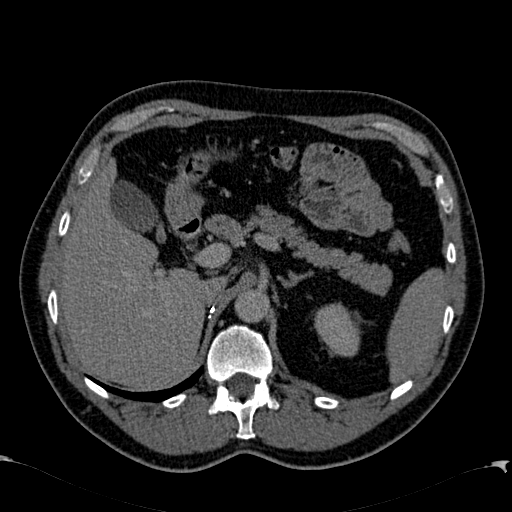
Picture 1: Delayed-phase CT, axial slice, soft-tissue window (W 450, L 110), mean of 3 thin slices.
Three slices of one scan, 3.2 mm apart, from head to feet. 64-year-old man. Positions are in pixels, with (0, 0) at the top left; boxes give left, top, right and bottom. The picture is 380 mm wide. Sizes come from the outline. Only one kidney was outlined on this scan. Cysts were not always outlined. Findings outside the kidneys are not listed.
- Left kidney: 44 × 30 mm, about 95 HU; <box>314 303 360 356</box>
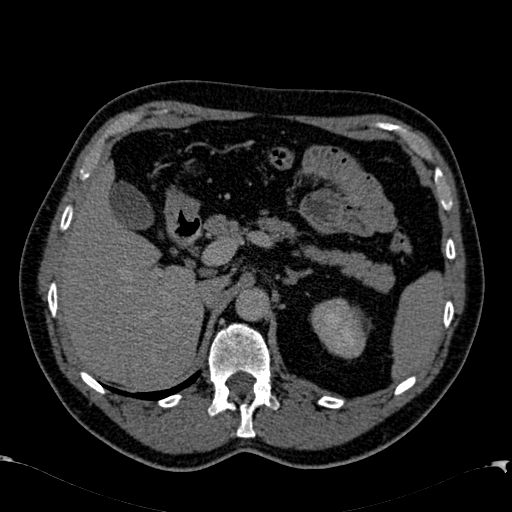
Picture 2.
- Left kidney: 50 × 38 mm, about 100 HU; <box>310 297 367 359</box>
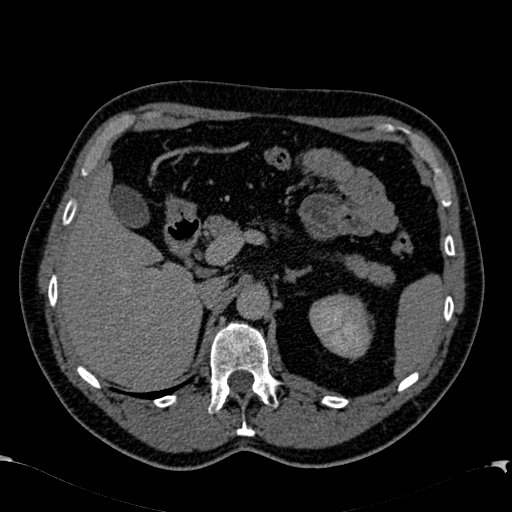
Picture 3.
- Left kidney: 55 × 44 mm, averaging 105 HU; <box>308 293 372 359</box>